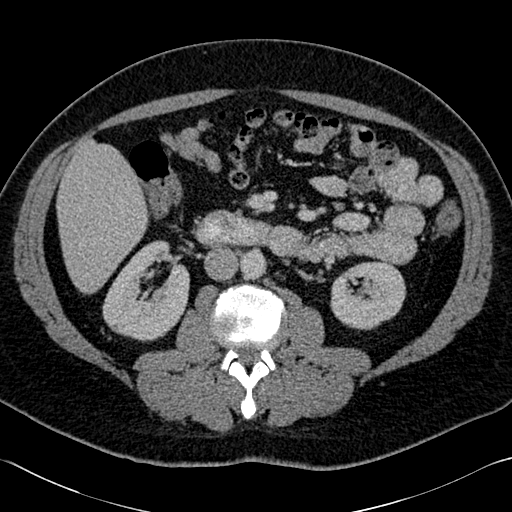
Contrast-enhanced CT, axial slice, soft-tissue window (W 350, L 50).
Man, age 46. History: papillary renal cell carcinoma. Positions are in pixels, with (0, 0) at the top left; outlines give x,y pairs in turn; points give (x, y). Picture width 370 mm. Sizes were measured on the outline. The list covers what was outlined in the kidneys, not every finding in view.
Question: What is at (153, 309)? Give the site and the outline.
Answer: Right kidney, 75 × 55 mm; outline (161,241,168,245,173,262,184,266,189,275,187,301,180,318,163,335,153,339,142,340,112,330,103,315,103,305,110,287,134,254,143,247).
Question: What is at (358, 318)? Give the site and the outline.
Answer: Left kidney, 57 mm in long axis; outline (362,263,388,264,399,270,405,285,405,296,399,311,391,319,369,329,359,329,342,323,335,317,330,304,333,282,348,269).